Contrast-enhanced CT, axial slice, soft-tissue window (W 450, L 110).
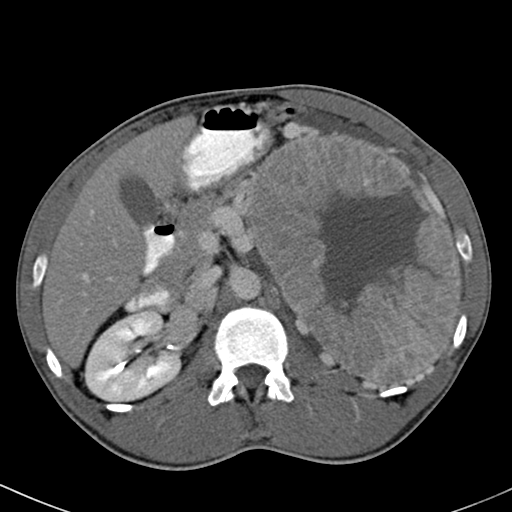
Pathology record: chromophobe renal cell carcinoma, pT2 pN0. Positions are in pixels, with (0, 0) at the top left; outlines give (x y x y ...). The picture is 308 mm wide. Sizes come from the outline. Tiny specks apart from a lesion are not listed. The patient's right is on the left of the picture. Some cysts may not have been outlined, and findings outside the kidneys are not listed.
Right kidney: 6.3 × 5.0 cm; outline (142 310 153 310 161 315 182 346 180 372 155 392 130 402 107 402 98 398 87 389 83 374 93 343 117 320). The picture shows the region outlined for the tumor in the left kidney, outline (308 133 339 133 363 142 368 148 356 152 361 167 365 167 368 171 365 183 377 181 375 187 381 191 394 189 403 194 410 193 423 207 448 224 459 263 460 298 449 343 423 375 404 383 376 385 346 372 329 360 285 303 260 257 250 231 247 195 260 163 273 149).